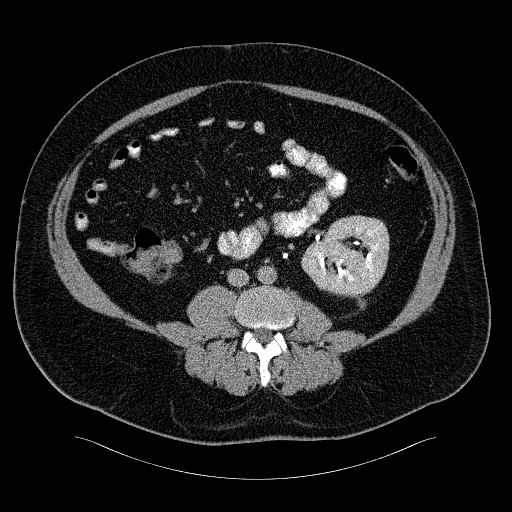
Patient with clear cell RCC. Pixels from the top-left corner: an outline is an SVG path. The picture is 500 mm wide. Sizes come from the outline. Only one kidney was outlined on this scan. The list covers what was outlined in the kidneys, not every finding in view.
[{"finding": "left kidney", "details": "9.2 × 7.7 cm, about 120 HU", "outline": "M355 215L374 217L382 221L388 234V258L379 283L369 292L358 296H343L320 289L301 265L307 248L316 240L322 239L330 224L342 217Z"}]
Axial slice of a contrast-enhanced CT, soft-tissue window (W 350, L 50).